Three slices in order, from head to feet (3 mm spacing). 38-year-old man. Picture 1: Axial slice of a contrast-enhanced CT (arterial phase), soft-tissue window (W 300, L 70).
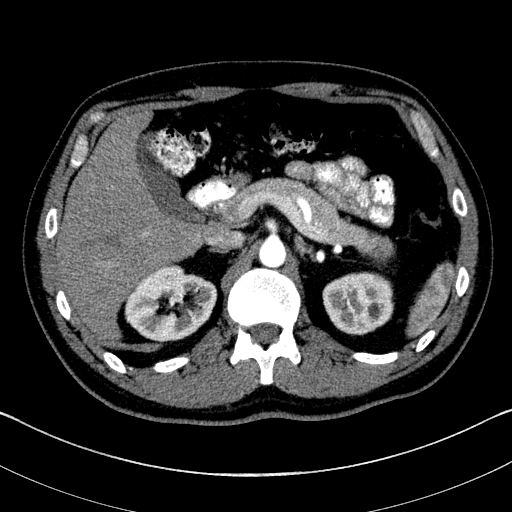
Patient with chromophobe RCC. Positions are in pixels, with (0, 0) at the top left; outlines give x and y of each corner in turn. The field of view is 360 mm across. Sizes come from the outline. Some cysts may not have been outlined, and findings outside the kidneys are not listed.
- Right kidney: 6.8 × 5.2 cm; <outline>178 266 184 272 202 277 214 286 217 298 210 315 195 332 185 337 164 341 147 338 126 320 125 306 128 296 146 275 163 267</outline>
- Left kidney: 5.2 × 4.5 cm; <outline>367 272 381 275 388 279 393 290 394 305 389 319 373 331 362 334 348 333 338 329 328 316 323 303 322 294 325 285 351 273</outline>
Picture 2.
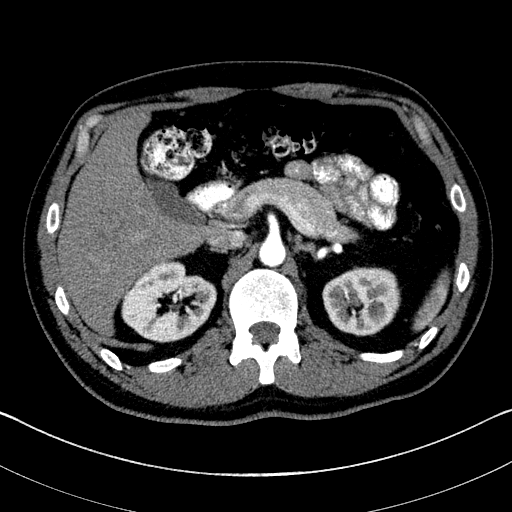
- Right kidney: 6.8 × 5.5 cm; <outline>174 261 182 263 187 274 202 277 210 282 215 290 215 301 207 319 191 334 171 341 148 339 124 322 122 304 125 294 145 272 156 264</outline>
- Left kidney: 5.6 × 4.8 cm; <outline>356 268 378 268 393 273 399 290 400 299 394 317 372 334 357 335 340 330 328 316 323 303 322 292 325 284</outline>
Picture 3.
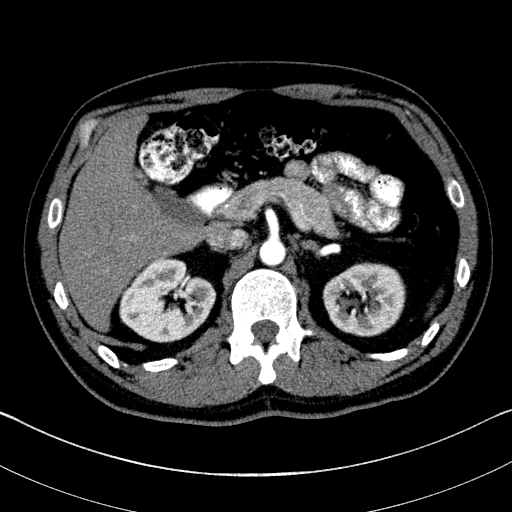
- Right kidney: 7.0 cm in long axis; <outline>159 259 176 259 183 261 191 276 207 280 215 294 207 317 195 331 185 337 160 342 147 339 136 333 123 323 119 315 120 299 133 279 149 263</outline>
- Left kidney: 5.8 × 5.2 cm; <outline>359 263 377 263 394 269 404 287 404 300 398 319 385 331 369 336 339 329 328 315 323 301 323 289 326 282</outline>